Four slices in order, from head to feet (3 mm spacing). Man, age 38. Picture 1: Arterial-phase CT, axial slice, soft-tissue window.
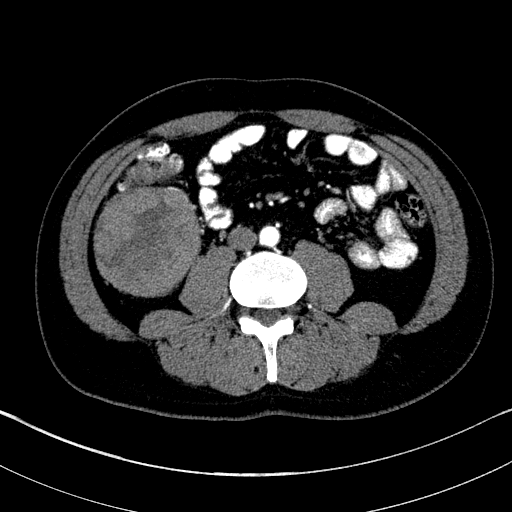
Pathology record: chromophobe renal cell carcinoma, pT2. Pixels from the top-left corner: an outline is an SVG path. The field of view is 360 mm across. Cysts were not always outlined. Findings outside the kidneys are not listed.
A right renal mass is seen (8.3 × 7.4 cm); outline M136 188H176L187 195L202 228L197 254L177 285L163 294L144 297L119 290L101 275L95 256L94 232L104 205L116 194Z.
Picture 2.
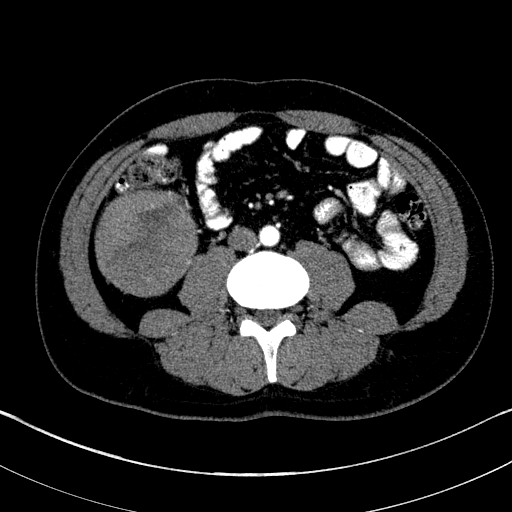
Right renal mass: 8.0 cm in long axis; outline M142 190L173 192L186 199L196 229V246L190 263L172 287L159 294L141 297L124 292L108 282L98 267L95 236L101 215L109 203L128 193Z.
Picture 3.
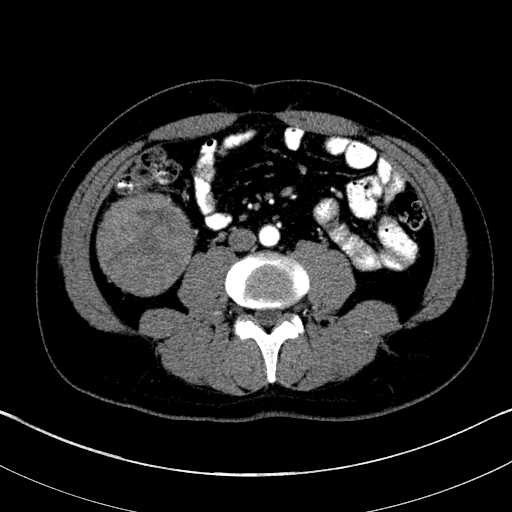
The picture shows a right renal mass, 7.3 × 6.8 cm; outline M158 193L170 197L172 203L185 214L192 230L193 245L186 268L170 287L156 294L139 295L116 286L102 271L97 253V231L104 213L112 203L129 196Z.
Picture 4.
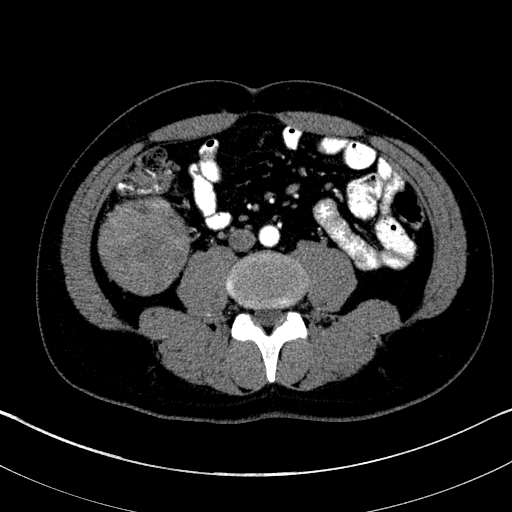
Right renal mass: 7.0 × 6.5 cm; outline M155 196L170 204L188 227L189 250L185 263L170 285L158 292L140 294L124 289L110 278L98 251L99 231L107 213L115 206L129 200Z.